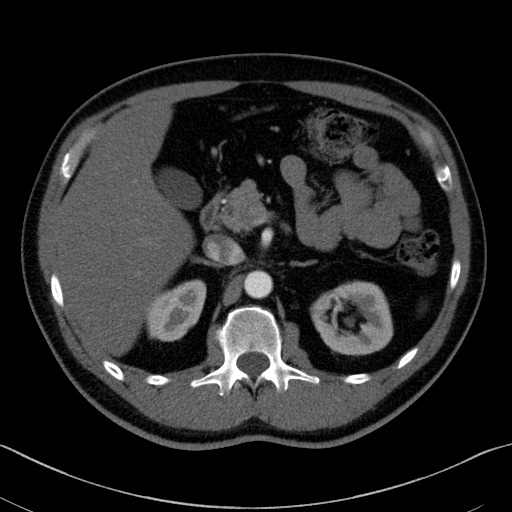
Picture 1: Axial slice of a contrast-enhanced CT, soft-tissue window (W 450, L 110).
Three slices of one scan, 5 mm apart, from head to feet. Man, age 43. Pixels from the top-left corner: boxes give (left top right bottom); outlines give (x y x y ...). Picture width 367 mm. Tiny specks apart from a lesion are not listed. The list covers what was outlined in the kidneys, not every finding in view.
- Right kidney: 5.6 × 3.4 cm, about 115 HU; outline (203 280 206 294 197 323 181 338 173 341 150 338 146 331 146 316 155 297 184 281)
- Left kidney (part 1 of 2): 0.9 × 0.8 cm; box (344 316 354 328)
- Left kidney (part 2 of 2): 6.2 cm in long axis, about 105 HU; outline (345 282 371 282 382 290 387 302 392 326 390 339 384 347 368 354 347 355 333 351 315 328 310 313 312 303 322 293)
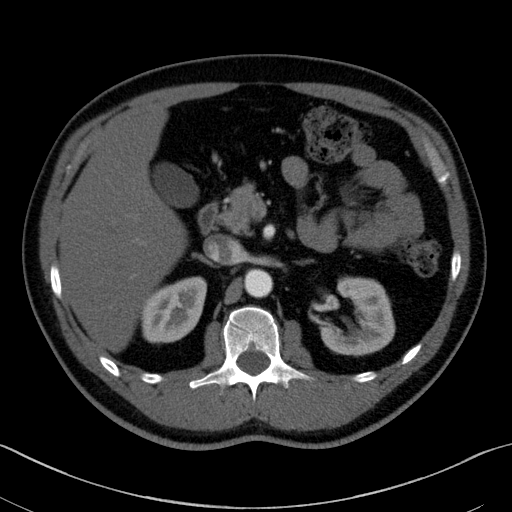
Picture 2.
- Right kidney: 6.1 cm in long axis, about 115 HU; outline (191 276 203 277 206 282 206 293 201 315 194 329 172 342 156 343 145 340 141 331 141 314 146 299 161 287)
- Left kidney (part 1 of 2): 1.7 cm in long axis; outline (326 293 335 294 340 304 339 309 323 312 319 311 320 304)
- Left kidney (part 2 of 2): 6.0 cm in long axis, mean 110 HU; outline (340 277 374 279 385 291 394 331 392 339 377 351 357 356 340 354 325 346 321 338 318 316 331 319 344 332 347 327 341 316 357 324 351 301 337 292)
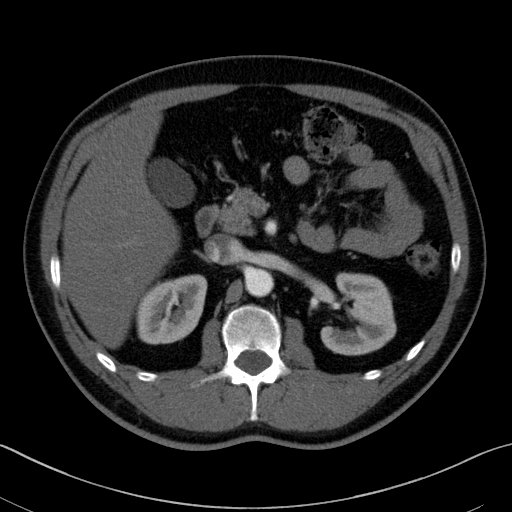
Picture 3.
- Right kidney: 6.5 × 4.3 cm, averaging 110 HU; outline (188 274 203 275 207 288 203 310 193 331 170 343 152 344 141 341 137 334 136 314 145 292 165 279)
- Left kidney: 6.3 × 5.5 cm, mean 115 HU; outline (340 272 375 276 383 282 389 293 396 332 374 351 359 355 339 354 325 346 321 340 320 332 324 325 329 324 345 330 356 323 349 321 343 308 330 309 327 303 330 290 339 297 342 296 335 280)